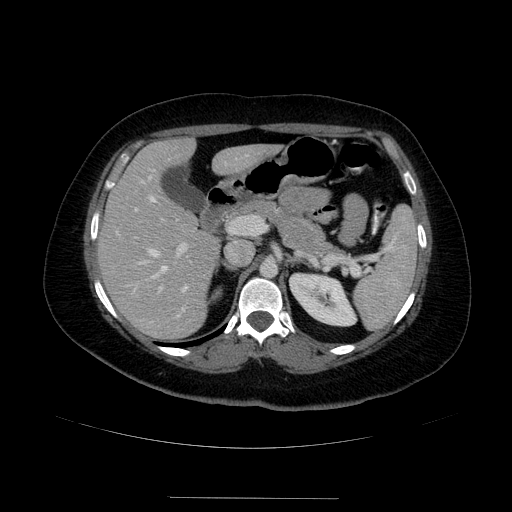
Picture 1: Contrast-enhanced CT, axial slice, soft-tissue window (W 450, L 110).
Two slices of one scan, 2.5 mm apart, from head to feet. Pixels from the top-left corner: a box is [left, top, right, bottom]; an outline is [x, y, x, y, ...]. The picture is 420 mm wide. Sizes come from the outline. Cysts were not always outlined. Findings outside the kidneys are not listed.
- Right kidney: 12 × 7 mm, about 65 HU; box [211, 288, 221, 300]
- Left kidney: 66 × 37 mm, about 200 HU; outline [293, 273, 316, 273, 336, 278, 341, 284, 357, 317, 356, 322, 353, 325, 327, 325, 315, 320, 305, 312, 291, 292, 289, 285, 290, 275]
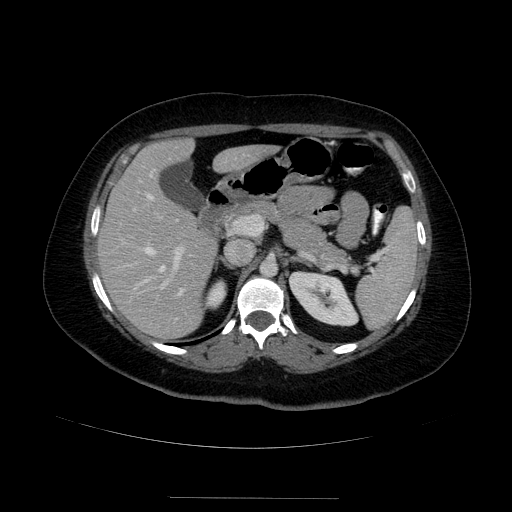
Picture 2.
- Right kidney: 27 × 16 mm, averaging 170 HU; outline [219, 279, 222, 279, 226, 283, 227, 287, 226, 295, 223, 302, 217, 309, 209, 309, 205, 303, 206, 294, 211, 283]
- Left kidney: 68 mm in long axis, about 200 HU; outline [300, 271, 337, 277, 357, 313, 357, 323, 352, 325, 331, 325, 315, 319, 294, 296, 289, 284, 290, 275]